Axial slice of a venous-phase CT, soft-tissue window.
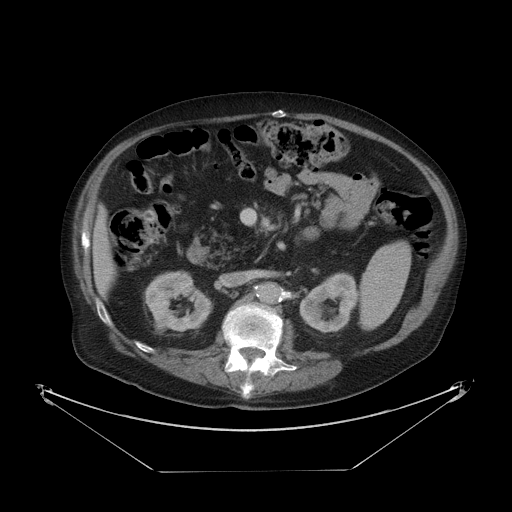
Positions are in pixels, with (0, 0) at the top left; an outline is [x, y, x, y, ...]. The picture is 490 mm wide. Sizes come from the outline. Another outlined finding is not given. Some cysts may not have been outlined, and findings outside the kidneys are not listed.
FINDINGS:
1. The right kidney is seen (6.7 × 5.7 cm); outline [178, 270, 190, 274, 194, 286, 210, 299, 211, 311, 199, 327, 177, 331, 168, 328, 167, 321, 162, 317, 154, 320, 145, 302, 145, 291, 151, 281, 160, 274].
2. The left kidney is seen (6.4 × 4.7 cm); outline [332, 274, 350, 274, 356, 284, 357, 299, 347, 324, 337, 331, 323, 332, 306, 324, 299, 312, 302, 299].